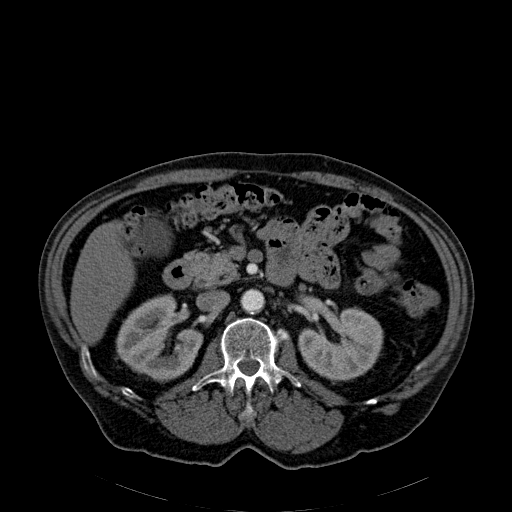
Axial slice of a contrast-enhanced CT (arterial phase), soft-tissue window.
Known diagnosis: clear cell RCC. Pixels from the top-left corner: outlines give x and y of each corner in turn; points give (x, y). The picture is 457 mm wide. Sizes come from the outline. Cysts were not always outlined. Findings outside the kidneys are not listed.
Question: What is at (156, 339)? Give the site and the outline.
Answer: Right kidney, 7.9 × 7.5 cm; <outline>168 294 176 301 176 311 182 310 186 317 181 323 173 326 170 330 170 344 163 350 161 355 171 354 177 334 182 329 192 326 202 333 202 343 188 370 169 380 158 381 132 370 119 358 116 349 116 339 123 321 129 313 150 298</outline>.
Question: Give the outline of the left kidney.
Answer: <outline>346 308 360 309 376 319 382 330 381 348 376 361 362 374 347 380 334 380 320 375 304 360 298 346 298 336 303 329 317 330 318 324 328 340 338 343 339 335 331 328 326 318 332 314 338 315</outline>, 7.7 cm in long axis.